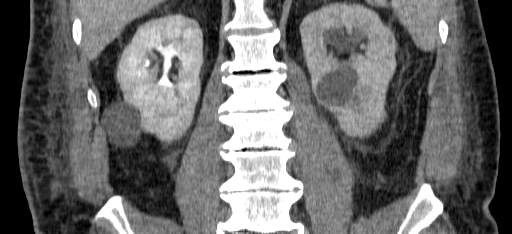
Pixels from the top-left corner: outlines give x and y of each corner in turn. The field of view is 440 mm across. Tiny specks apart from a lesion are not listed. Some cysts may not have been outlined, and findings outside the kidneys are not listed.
Cyst in the right kidney: 41 × 36 mm, mean 15 HU; <outline>125 101 137 107 141 112 142 118 139 139 132 146 121 146 115 144 102 126 101 120 104 110 112 103</outline>. The picture shows the right kidney, 112 × 74 mm; <outline>166 14 181 14 195 19 202 30 200 91 187 131 172 142 163 142 154 134 142 130 142 112 131 103 123 100 115 73 121 52 139 24</outline>. The outer part of the cyst in the left kidney (part 1 of 2) is seen (43 mm in long axis); <outline>340 65 351 66 358 76 353 100 345 106 325 106 320 104 315 90 321 75 335 70</outline>. Outer part of the cyst in the left kidney (part 2 of 2): 34 × 27 mm; <outline>360 100 366 100 368 105 383 105 386 116 380 126 369 135 360 137 358 134 359 122 361 118 359 108</outline>. The picture shows the left kidney, <outline>331 2 359 3 373 9 381 20 391 28 397 44 394 55 395 68 388 82 384 104 367 104 366 100 360 100 360 118 356 135 348 135 342 130 337 119 326 107 345 107 353 100 359 78 357 72 348 64 340 64 335 69 321 75 315 86 316 97 312 90 311 75 303 54 299 31 302 19 309 12</outline>.
Coronal reformat of a contrast-enhanced CT, soft-tissue window (W 360, L 60).